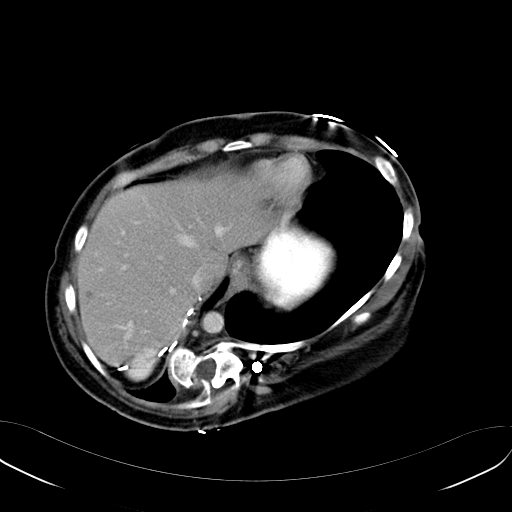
Picture 1: Venous-phase CT, axial slice, soft-tissue window (W 400, L 90).
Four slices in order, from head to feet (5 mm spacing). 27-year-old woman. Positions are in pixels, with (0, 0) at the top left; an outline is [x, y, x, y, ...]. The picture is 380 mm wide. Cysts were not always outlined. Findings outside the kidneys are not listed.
- Right kidney: 25 × 17 mm, mean 185 HU; outline [147, 352, 150, 353, 150, 358, 153, 364, 153, 369, 152, 373, 146, 379, 138, 381, 131, 380, 127, 378, 126, 376, 126, 372, 129, 368, 133, 358, 139, 354]
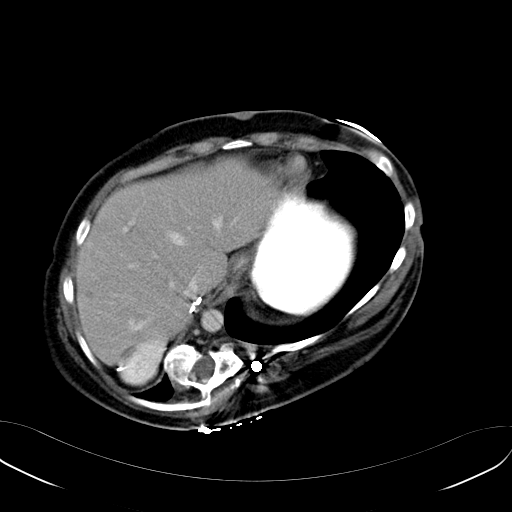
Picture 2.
- Right kidney: 40 mm in long axis, about 190 HU; outline [141, 343, 159, 343, 162, 347, 156, 376, 141, 385, 130, 385, 122, 382, 117, 371, 120, 361]
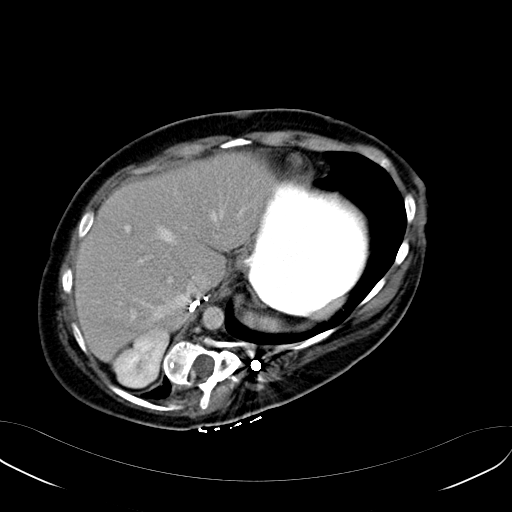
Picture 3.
| Finding | Details | Position |
|---|---|---|
| Right kidney | 52 × 33 mm, about 190 HU | outline [156, 329, 165, 331, 168, 334, 168, 342, 156, 379, 146, 386, 137, 388, 118, 383, 111, 368, 114, 358, 123, 350, 131, 346, 139, 335] |
| Left kidney | 20 × 9 mm, averaging 110 HU | outline [248, 313, 251, 313, 258, 316, 264, 316, 269, 319, 270, 325, 265, 328, 251, 326, 248, 324, 246, 315] |
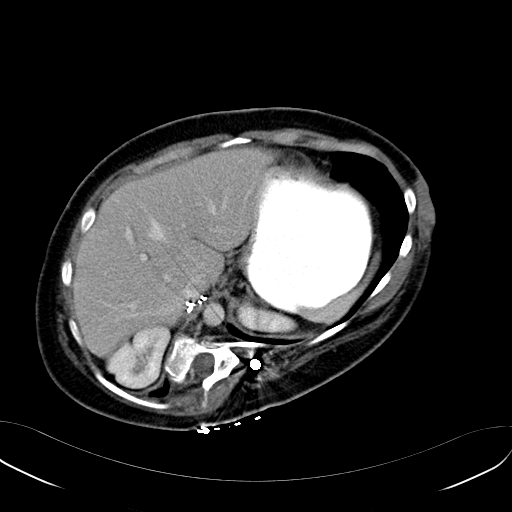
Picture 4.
| Finding | Details | Position |
|---|---|---|
| Right kidney | 55 × 37 mm, averaging 175 HU | outline [155, 326, 168, 328, 169, 340, 158, 378, 139, 388, 117, 383, 106, 368, 109, 356, 123, 344, 131, 341, 139, 330] |
| Left kidney | 39 mm in long axis, mean 185 HU | outline [247, 304, 276, 313, 286, 320, 286, 327, 279, 331, 249, 328, 238, 321, 238, 308] |